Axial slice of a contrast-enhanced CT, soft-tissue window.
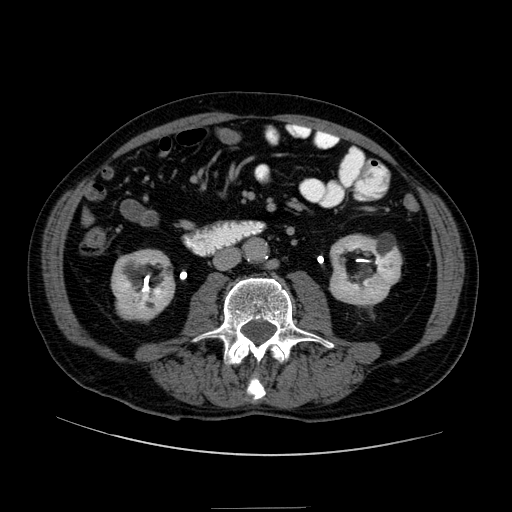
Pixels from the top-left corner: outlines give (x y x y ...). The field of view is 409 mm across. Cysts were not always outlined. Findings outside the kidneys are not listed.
FINDINGS:
1. Cyst in the lower pole of the right kidney: 20 × 16 mm; outline (129 262 132 262 135 267 141 266 144 269 139 284 131 284 122 272 123 266).
2. The picture shows the right kidney, 63 mm in long axis; outline (146 248 160 250 171 263 165 269 173 273 173 298 160 314 147 322 123 319 116 314 115 299 111 288 111 277 117 258).
3. The left kidney is seen (66 × 61 mm); outline (352 234 375 238 376 253 381 256 391 251 396 244 403 259 401 276 384 299 365 307 344 302 331 294 329 288 332 270 330 251 331 244 338 239).
4. A cyst in the left kidney is seen (20 × 15 mm); outline (384 233 389 233 394 237 395 244 391 251 384 255 380 255 377 253 376 250 377 238).